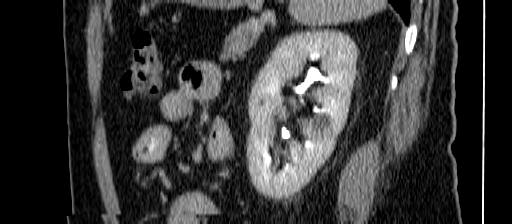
Contrast-enhanced CT (delayed phase), sagittal reformat, soft-tissue window (W 360, L 60).
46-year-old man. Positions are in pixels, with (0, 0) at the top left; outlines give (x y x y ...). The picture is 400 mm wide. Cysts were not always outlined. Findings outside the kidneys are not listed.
The left kidney is seen (14.4 cm in long axis); outline (307 29 337 29 352 38 358 52 357 73 345 124 328 158 296 195 280 201 264 197 252 184 246 155 251 126 248 100 252 83 271 52 285 36). A left renal mass is seen (2.1 cm in long axis, about 40 HU); outline (316 112 328 112 332 120 331 133 322 136 319 135 316 136 312 133 309 119).
Tissue diagnosis of the left renal mass: clear cell renal cell carcinoma.